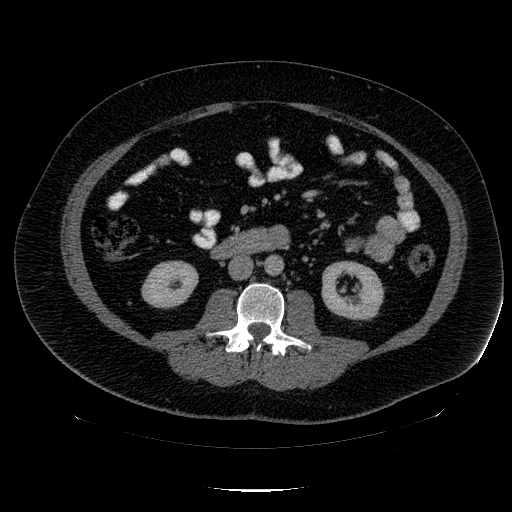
Axial slice of a contrast-enhanced CT, soft-tissue window (W 450, L 110).
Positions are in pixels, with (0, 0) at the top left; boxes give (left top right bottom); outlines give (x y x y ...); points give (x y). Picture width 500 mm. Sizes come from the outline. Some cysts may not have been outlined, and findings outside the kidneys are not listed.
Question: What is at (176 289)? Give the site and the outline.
Answer: Right kidney, 60 × 45 mm, averaging 130 HU; outline (181 260 196 269 198 281 187 300 179 305 160 308 152 306 143 299 141 287 150 270 161 262).
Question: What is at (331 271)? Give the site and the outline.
Answer: Left kidney, 68 × 58 mm, averaging 130 HU; outline (348 260 374 270 383 288 383 299 378 314 367 320 349 319 330 312 321 294 322 274 325 267 337 261).
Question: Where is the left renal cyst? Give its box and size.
Answer: Box (351 296 359 305), 10 × 10 mm.